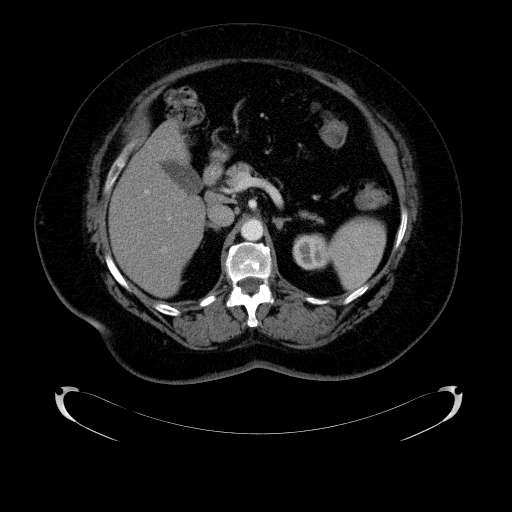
Picture 1: Axial slice of a contrast-enhanced CT, soft-tissue window (W 400, L 90).
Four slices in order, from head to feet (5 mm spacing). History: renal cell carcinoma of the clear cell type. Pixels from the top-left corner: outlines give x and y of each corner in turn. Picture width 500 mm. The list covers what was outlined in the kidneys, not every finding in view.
The picture shows the left kidney, 4.2 × 3.8 cm, about 115 HU; <outline>300 234 321 234 325 237 329 245 329 263 322 269 304 269 297 265 293 258 293 241</outline>.
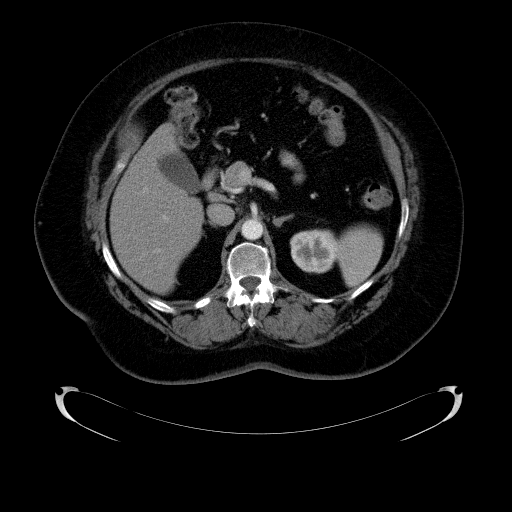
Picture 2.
Left kidney: 4.9 cm in long axis; <outline>315 229 332 231 337 248 332 267 324 272 317 273 305 271 297 266 290 251 290 239 293 234</outline>.
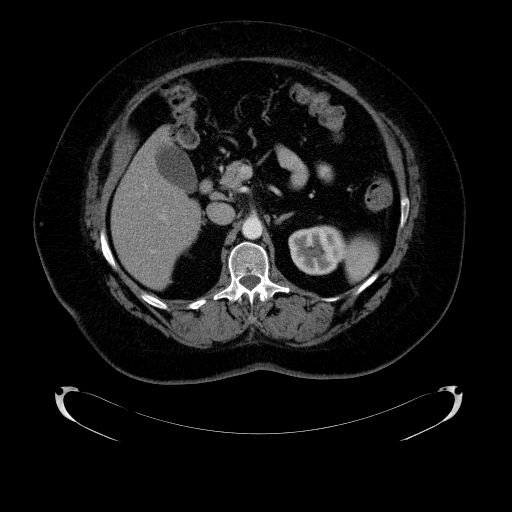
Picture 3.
Left kidney: 5.8 × 5.0 cm; <outline>325 225 335 227 342 234 345 244 345 253 335 269 322 274 311 274 299 269 290 255 288 240 290 234 311 227</outline>.
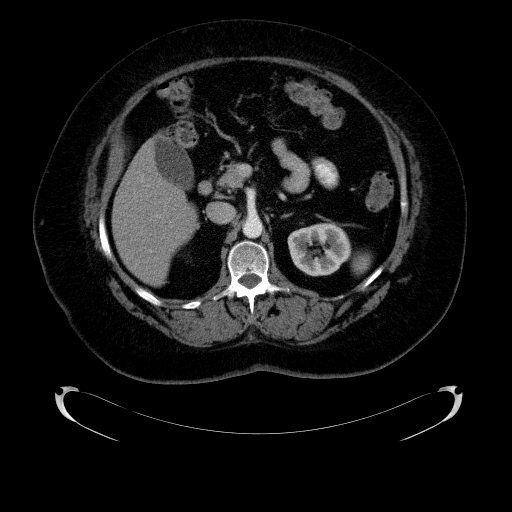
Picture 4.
The picture shows the left kidney, 6.4 cm in long axis; <outline>320 223 335 224 349 239 351 249 348 259 338 269 326 275 313 276 303 272 293 263 287 238 293 231</outline>.